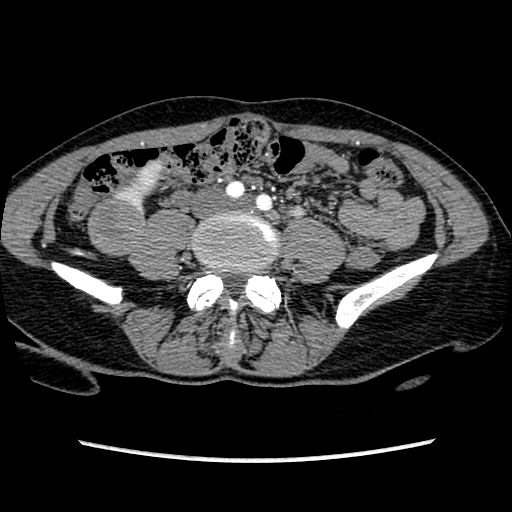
Picture 1: Arterial-phase CT, axial slice, soft-tissue window (W 350, L 50).
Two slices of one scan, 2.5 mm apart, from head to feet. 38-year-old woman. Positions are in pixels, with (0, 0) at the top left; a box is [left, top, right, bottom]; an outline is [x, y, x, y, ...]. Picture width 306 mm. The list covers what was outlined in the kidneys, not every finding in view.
FINDINGS:
1. Tumor in the lower pole of the right kidney: 36 × 35 mm, about 65 HU; outline [113, 197, 124, 199, 134, 204, 143, 213, 142, 235, 136, 246, 127, 254, 105, 254, 90, 241, 89, 217, 95, 206, 103, 199].
2. The right kidney is seen (about 130 HU); outline [160, 159, 163, 166, 161, 178, 153, 192, 144, 198, 143, 212, 131, 202, 113, 196, 120, 184, 127, 183, 135, 169, 144, 166, 148, 161, 156, 162].
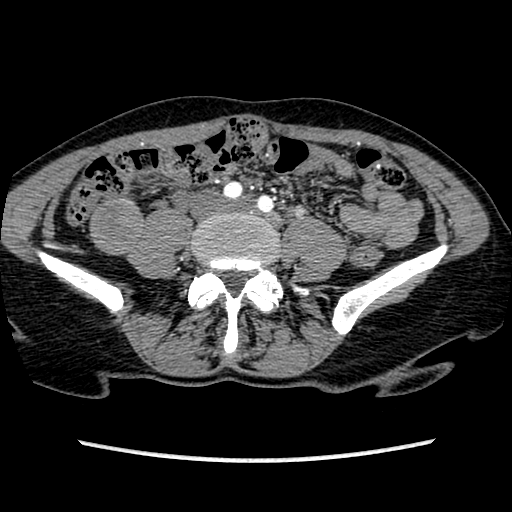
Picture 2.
FINDINGS:
1. A tumor in the lower pole of the right kidney is seen (35 × 33 mm, mean 60 HU); outline [115, 198, 134, 203, 142, 213, 143, 219, 141, 235, 131, 249, 120, 255, 107, 254, 98, 249, 89, 235, 90, 219, 95, 208, 100, 203].
2. The right kidney (part 1 of 3) is seen; outline [122, 196, 129, 197, 133, 199, 136, 205, 118, 197].
3. The picture shows the right kidney (part 2 of 3), 4 × 3 mm; box [140, 181, 146, 185].
4. The picture shows the right kidney (part 3 of 3), 6 × 3 mm; box [144, 168, 153, 173].
IMPRESSION: The tumor in the lower pole of the right kidney proved to be papillary RCC.